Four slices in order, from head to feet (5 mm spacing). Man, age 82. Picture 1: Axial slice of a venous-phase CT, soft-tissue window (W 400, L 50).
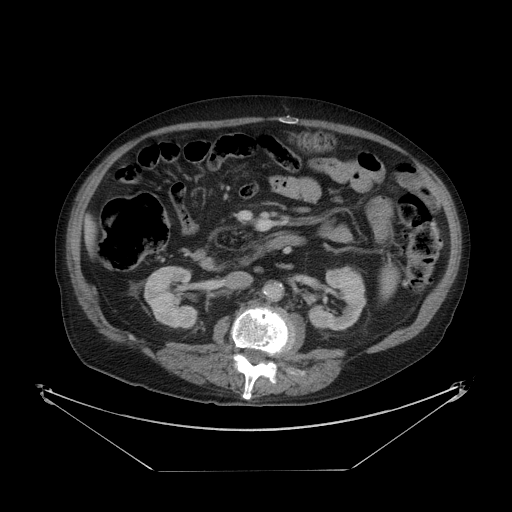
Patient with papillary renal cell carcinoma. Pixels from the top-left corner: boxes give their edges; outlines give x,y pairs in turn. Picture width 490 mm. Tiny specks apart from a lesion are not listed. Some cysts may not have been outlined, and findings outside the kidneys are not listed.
FINDINGS:
1. Right kidney: 6.5 cm in long axis; outline (170,266,190,271,193,289,185,292,193,294,195,298,193,300,184,298,179,304,188,305,197,310,197,318,192,327,171,327,155,319,144,297,147,278,153,271).
2. The picture shows the left kidney, 6.8 cm in long axis; outline (342,267,356,270,364,283,366,301,356,322,342,330,314,327,308,313,314,304,323,303,317,297,322,292,321,285,325,283,326,271).
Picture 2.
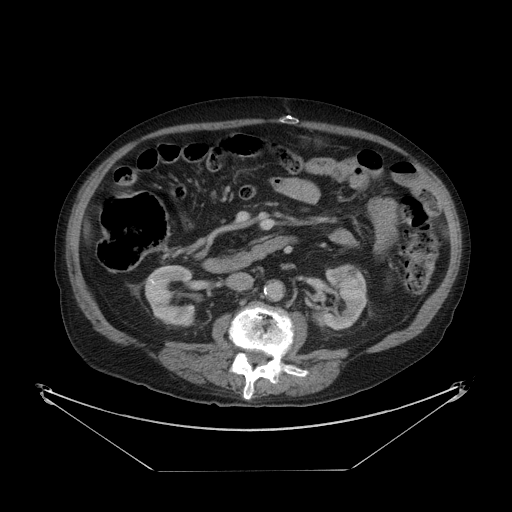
FINDINGS:
1. The right kidney is seen (6.3 × 5.0 cm); outline (176,265,190,271,193,290,186,288,179,280,170,282,168,288,171,292,195,294,194,299,174,295,171,302,178,306,193,305,191,324,166,324,154,316,145,295,145,283,149,274,159,267).
2. Left kidney: 6.6 cm in long axis; outline (346,264,352,265,360,271,366,286,367,300,360,316,350,327,341,329,316,324,312,314,321,304,319,299,323,281,326,280,325,270).
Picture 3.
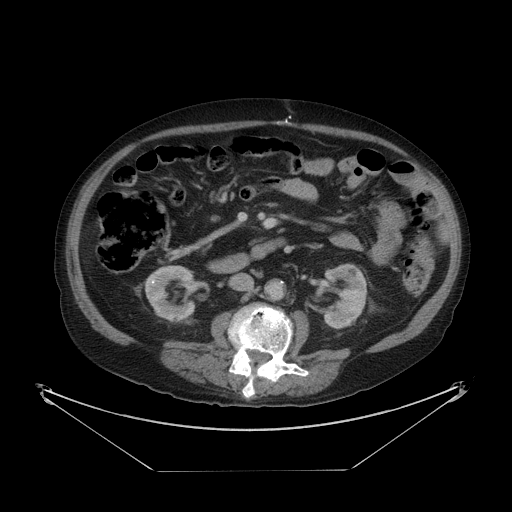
FINDINGS:
1. The right kidney is seen (5.6 × 4.9 cm); outline (180,266,190,270,193,274,196,289,189,297,194,303,193,312,178,322,157,316,146,295,145,281,160,267).
2. The left kidney is seen (6.5 × 4.5 cm); outline (349,263,361,270,366,281,364,308,348,326,331,327,325,323,320,308,331,304,339,296,325,291,322,295,325,298,321,298,322,281,325,270).
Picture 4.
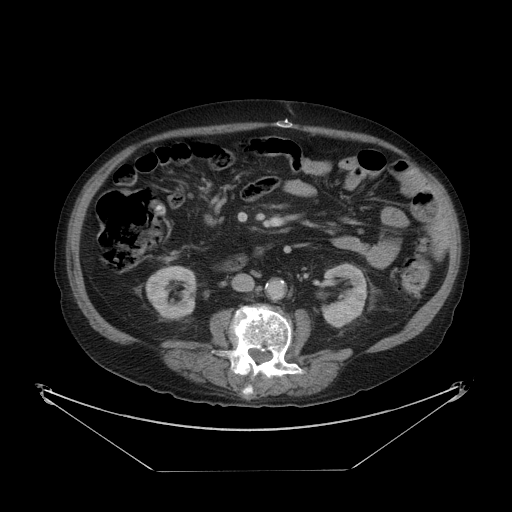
FINDINGS:
1. The right kidney is seen (5.3 × 5.3 cm); outline (180,266,191,270,196,281,193,310,179,319,160,316,147,298,145,287,148,278,164,267).
2. Left kidney (part 1 of 2): 0.9 × 0.8 cm; box (left=320, top=291, right=328, bottom=299).
3. The picture shows the left kidney (part 2 of 2), 6.3 × 4.6 cm; outline (348,263,364,274,367,295,360,316,348,324,335,327,325,321,321,306,322,304,334,302,338,298,339,289,351,286,345,285,345,281,342,280,334,286,321,288,321,283,325,270).